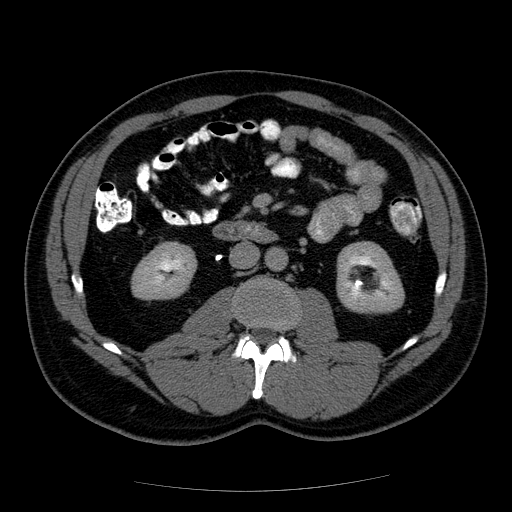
Delayed-phase CT, axial slice, soft-tissue window (W 450, L 110).
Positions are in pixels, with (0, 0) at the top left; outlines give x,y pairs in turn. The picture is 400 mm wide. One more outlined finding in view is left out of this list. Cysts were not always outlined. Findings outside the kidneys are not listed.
Right kidney: 59 mm in long axis; outline (167,241,176,241,191,247,197,266,187,291,173,299,147,300,133,297,131,278,143,256,157,244). The picture shows the left kidney, 64 × 53 mm; outline (370,241,387,252,404,292,403,302,399,308,387,313,367,314,351,311,341,303,336,290,336,265,338,254,342,248,351,243).